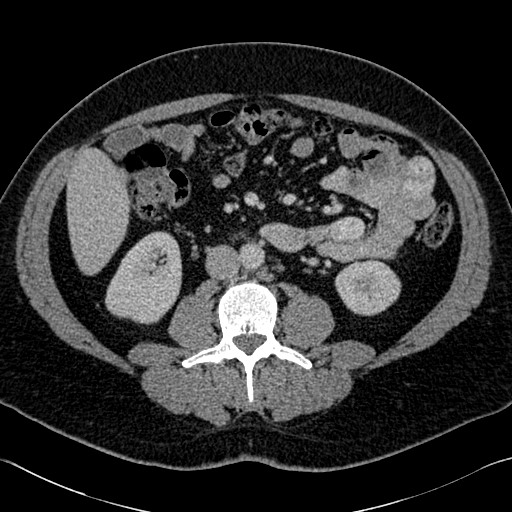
Contrast-enhanced CT, axial slice, soft-tissue window (W 350, L 50).
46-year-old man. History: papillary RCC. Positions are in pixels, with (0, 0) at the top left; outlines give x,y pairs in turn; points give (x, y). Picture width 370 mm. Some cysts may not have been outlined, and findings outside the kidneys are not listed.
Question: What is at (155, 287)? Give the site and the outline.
Answer: Right kidney, 71 × 48 mm, mean 95 HU; outline (149,233,168,233,179,247,181,283,174,302,155,322,141,323,116,316,108,309,106,297,122,257).
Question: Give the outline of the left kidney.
Answer: Outline (365,260,383,263,400,282,398,297,384,310,373,314,354,312,341,300,335,285,336,276,341,270), 48 mm in long axis, averaging 95 HU.